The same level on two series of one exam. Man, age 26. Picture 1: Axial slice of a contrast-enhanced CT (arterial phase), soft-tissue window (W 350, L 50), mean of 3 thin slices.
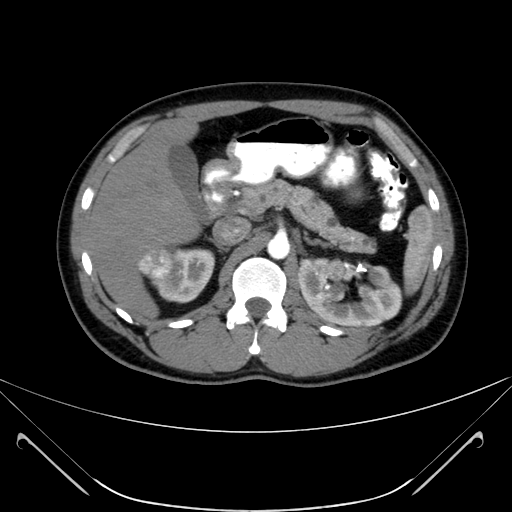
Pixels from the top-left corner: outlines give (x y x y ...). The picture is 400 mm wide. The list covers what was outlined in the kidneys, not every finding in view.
| Finding | Details | Position |
|---|---|---|
| Right renal mass | 3.0 × 2.4 cm, averaging 100 HU | outline (165 249 171 251 174 259 174 266 170 275 164 278 153 281 143 275 137 267 137 261 139 257 149 250) |
| Right kidney | 5.4 × 3.9 cm, mean 90 HU | outline (203 249 212 252 214 258 212 273 196 299 179 302 164 299 159 295 151 281 170 275 175 265 172 250) |
| Left kidney | 8.6 × 5.4 cm | outline (316 258 324 258 354 266 360 263 384 267 400 291 400 306 394 317 374 325 327 322 308 306 301 293 298 275 301 261 308 259 312 262) |
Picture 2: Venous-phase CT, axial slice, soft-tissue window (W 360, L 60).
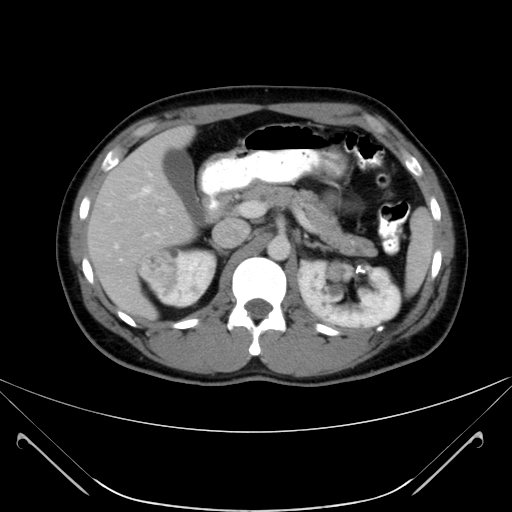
| Finding | Details | Position |
|---|---|---|
| Right renal mass | 3.7 × 3.3 cm, mean 115 HU | outline (173 247 177 248 178 254 175 260 178 266 178 271 176 281 166 288 157 288 149 286 139 275 138 272 139 263 142 257 149 252) |
| Right kidney | about 160 HU | outline (195 248 215 253 214 275 204 294 194 304 184 307 164 304 149 287 165 289 176 282 179 267 176 260 179 249) |
| Left kidney | 8.6 cm in long axis | outline (321 259 330 262 324 274 334 283 332 289 339 292 342 287 337 283 346 273 340 262 353 267 366 263 385 268 400 293 401 302 396 315 370 327 324 323 307 309 301 298 298 273 301 260) |
The right renal mass measures 100 HU on picture 1 (arterial phase) and 115 HU on picture 2 (venous phase).
Tissue diagnosis of the right renal mass: clear cell RCC.